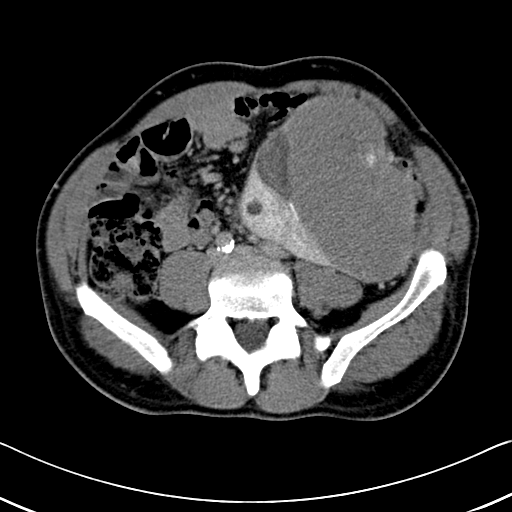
Axial slice of a contrast-enhanced CT (delayed phase), soft-tissue window.
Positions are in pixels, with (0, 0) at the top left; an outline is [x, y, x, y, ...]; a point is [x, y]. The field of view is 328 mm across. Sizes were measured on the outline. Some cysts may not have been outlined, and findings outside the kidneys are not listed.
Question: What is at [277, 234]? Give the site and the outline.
Answer: Left kidney; outline [252, 163, 262, 184, 293, 211, 305, 240, 327, 265, 297, 258, 275, 243, 260, 239, 248, 231, 241, 218, 240, 201].
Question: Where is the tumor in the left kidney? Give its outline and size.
Answer: Outline [336, 94, 356, 99, 375, 111, 384, 125, 387, 155, 416, 185, 418, 193, 415, 244, 403, 275, 384, 281, 364, 282, 328, 265, 305, 240, 293, 211, 262, 183, 254, 163, 257, 149, 268, 131, 278, 127, 290, 110, 309, 98], 12.9 × 8.7 cm.
The tumor in the left kidney proved to be papillary RCC.